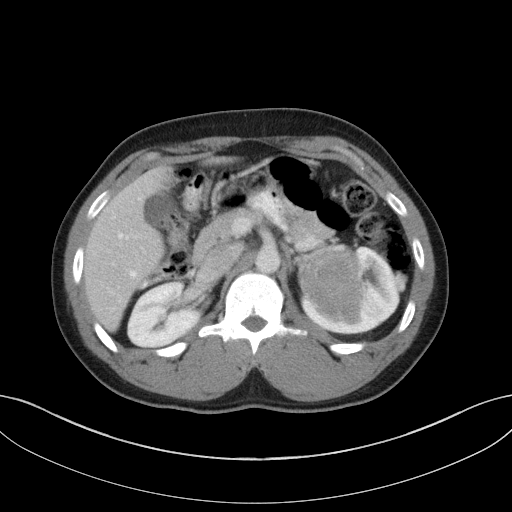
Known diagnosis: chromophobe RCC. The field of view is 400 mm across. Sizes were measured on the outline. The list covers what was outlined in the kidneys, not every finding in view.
- Right kidney: 64 × 45 mm
- Tumor in the left kidney: 57 × 51 mm
- Left kidney
Axial slice of a contrast-enhanced CT (venous phase), soft-tissue window.